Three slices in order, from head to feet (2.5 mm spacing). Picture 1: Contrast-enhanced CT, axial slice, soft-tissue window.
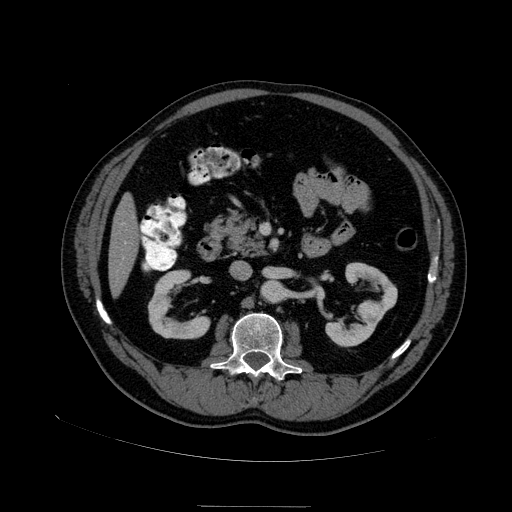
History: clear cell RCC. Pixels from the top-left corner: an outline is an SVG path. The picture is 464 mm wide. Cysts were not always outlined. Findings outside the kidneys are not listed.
- Right kidney: outline M182 269L190 273L189 280L171 293L172 306L165 315L183 321L193 318L192 313L196 315L205 310L204 314L210 322L207 332L199 338H165L155 333L149 322L147 305L156 282L167 272Z
- Left kidney: outline M362 262L378 269L396 285L397 290L396 303L387 310L368 339L357 345L342 347L334 343L325 333L324 327L328 321L326 318L328 313L333 314L334 320L336 318L346 316L343 322L347 325L355 322L360 323L353 314L351 309L352 305H354L352 310L355 312L357 305L363 300H379L382 293L381 290H368L370 283L367 280L360 279L352 285L346 280L345 269L348 263Z
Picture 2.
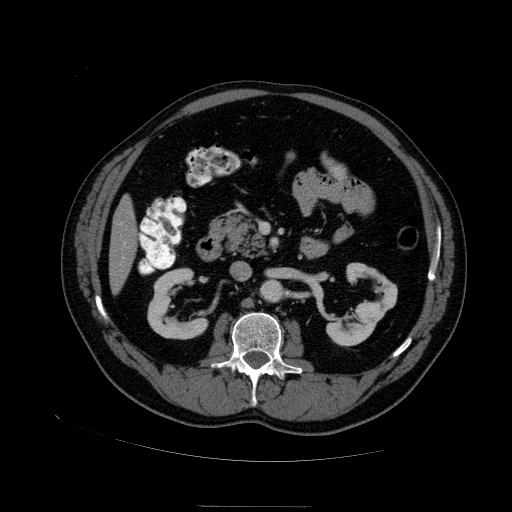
- Right kidney: outline M183 267L189 268L193 276L187 284L174 286V293L170 297V303L173 306L166 314L175 315L179 321H187L193 312L204 310L208 325L204 333L193 338H165L152 330L147 320L148 305L154 293L153 285L164 273Z
- Left kidney: outline M359 262L376 269L396 284V303L377 322L367 339L355 345L341 346L334 343L326 333L328 315L333 313L341 317L347 311L350 314L349 307L353 308L363 300H375L377 296L372 289L370 278H358L352 285L347 280L348 264Z
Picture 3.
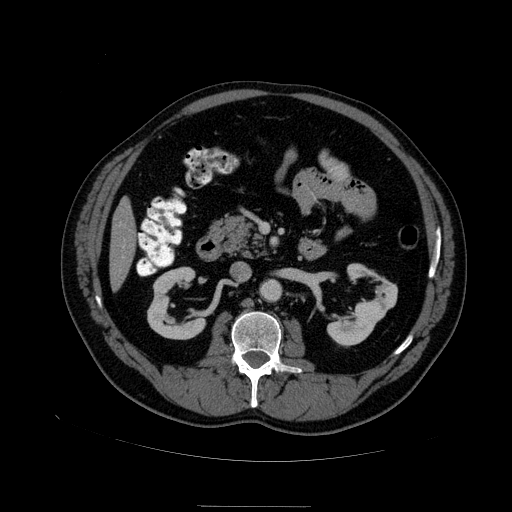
- Right kidney: outline M180 267L191 268L194 277L184 285L176 284L169 291L170 302L175 305L168 307L167 313L179 322L188 314V309L201 310L205 321L202 332L186 339L163 337L151 329L147 320L154 281L163 273Z
- Left kidney: outline M351 263H360L396 284V303L387 310L367 338L360 343L344 346L335 343L327 333V324L331 320L328 317L333 313L346 314L348 306L353 308L362 297L372 299L375 286L380 283L371 282L369 277L359 278L356 284H352L348 278L347 267Z